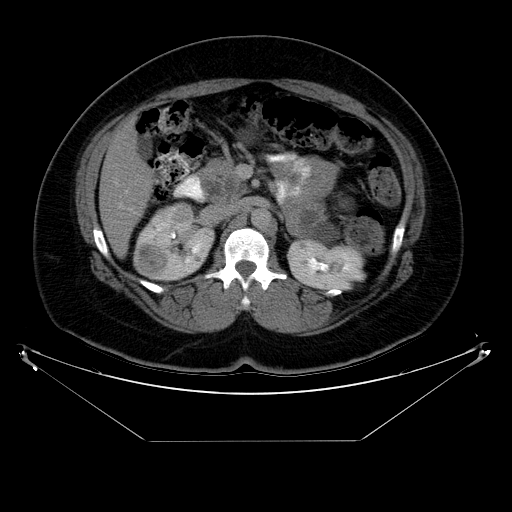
Axial slice of a contrast-enhanced CT, soft-tissue window (W 400, L 90).
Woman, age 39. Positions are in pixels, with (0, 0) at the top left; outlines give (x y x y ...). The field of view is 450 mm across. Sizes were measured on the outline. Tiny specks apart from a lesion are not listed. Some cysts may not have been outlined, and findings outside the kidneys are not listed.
- Right kidney: 76 × 62 mm, averaging 130 HU; outline (184 202 193 208 202 224 212 231 214 237 212 247 200 268 189 276 170 282 149 279 140 273 151 276 160 273 168 258 159 247 145 246 139 250 134 263 137 237 158 210)
- Left kidney: 74 × 44 mm, averaging 140 HU; outline (307 239 321 242 328 248 341 244 351 246 363 254 365 260 363 269 367 276 363 282 349 290 313 288 300 282 292 274 287 258 289 247 296 240)